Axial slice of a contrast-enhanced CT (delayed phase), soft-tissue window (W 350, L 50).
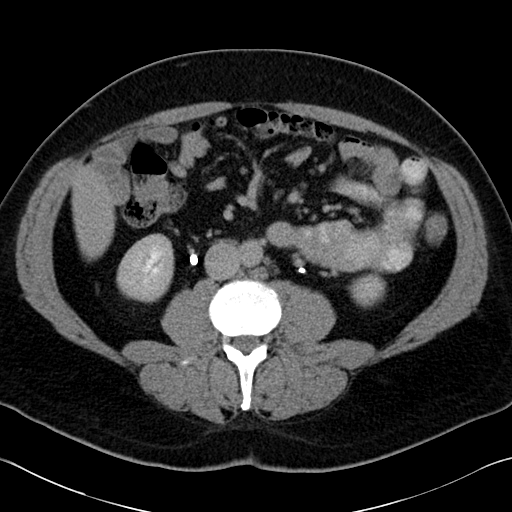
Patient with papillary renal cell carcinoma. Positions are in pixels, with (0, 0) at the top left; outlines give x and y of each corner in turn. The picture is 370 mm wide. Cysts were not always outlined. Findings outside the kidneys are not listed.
| Finding | Details | Position |
|---|---|---|
| Right kidney | 53 mm in long axis | <outline>152 233 161 233 169 239 173 254 173 272 166 292 152 302 126 297 119 292 116 281 117 269 123 255 142 238</outline> |
| Left kidney | 27 × 23 mm | <outline>368 273 379 275 385 282 384 293 382 299 368 306 363 306 357 304 351 296 349 289 352 281</outline> |